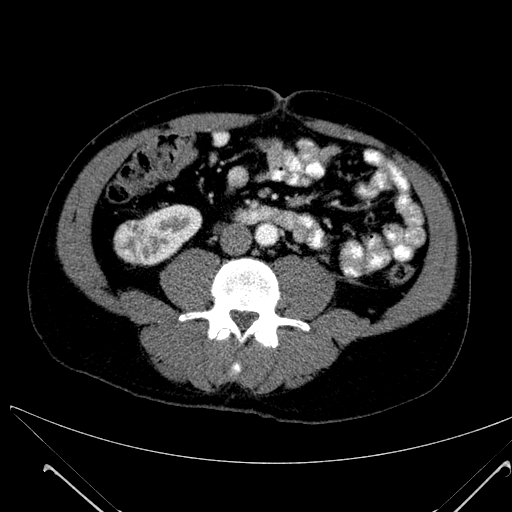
Picture 1: Contrast-enhanced CT, axial slice, soft-tissue window.
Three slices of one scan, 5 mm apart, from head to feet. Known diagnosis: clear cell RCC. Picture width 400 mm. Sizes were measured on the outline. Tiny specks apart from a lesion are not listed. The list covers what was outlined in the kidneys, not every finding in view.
Right renal mass: 3.3 cm in long axis. The picture shows the right kidney.
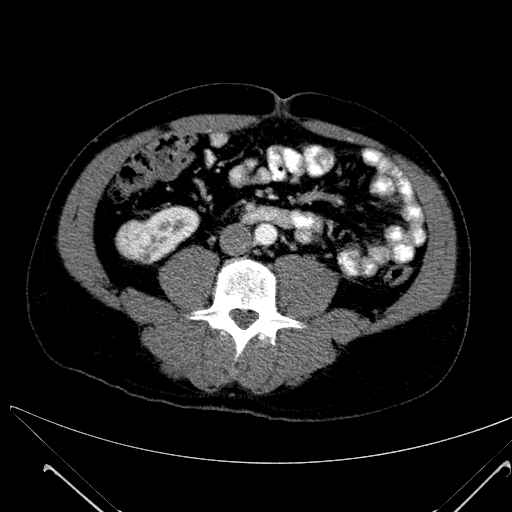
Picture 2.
Right renal mass: 3.6 × 2.9 cm. The picture shows the right kidney.
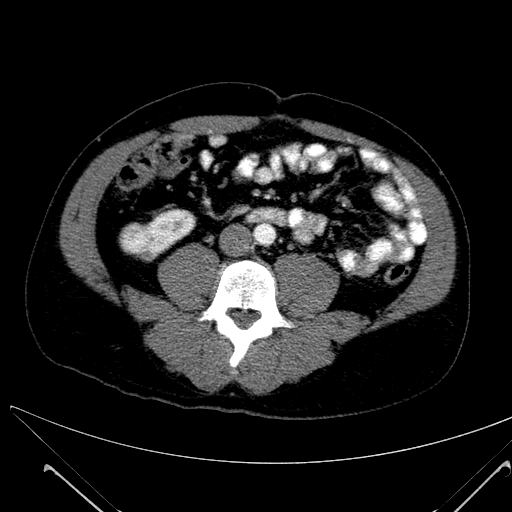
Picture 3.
The picture shows a right renal mass, 3.4 × 2.5 cm. The picture shows the right kidney.